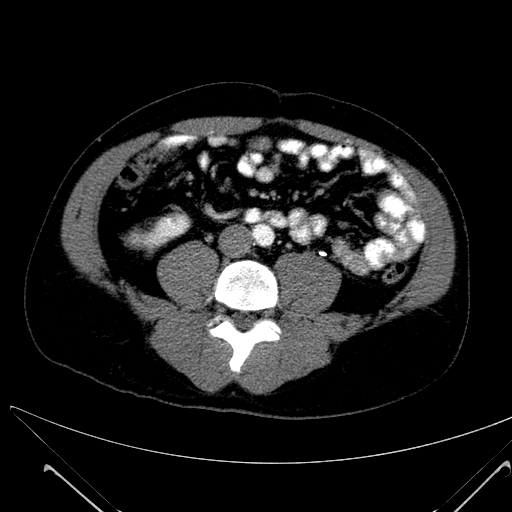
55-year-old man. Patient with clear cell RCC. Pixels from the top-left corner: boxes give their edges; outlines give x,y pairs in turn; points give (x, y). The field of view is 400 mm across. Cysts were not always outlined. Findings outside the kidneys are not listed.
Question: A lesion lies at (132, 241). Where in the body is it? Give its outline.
Answer: Edge of the right renal mass (part 1 of 2), 1.7 × 1.7 cm; outline (135,228,139,229,144,239,143,245,139,248,132,248,127,246,123,238).
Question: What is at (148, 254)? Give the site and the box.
Answer: Edge of the right renal mass (part 2 of 2), 0.7 × 0.5 cm; box (left=145, top=250, right=152, bottom=256).
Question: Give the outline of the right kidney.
Answer: Outline (171,212,184,212,189,216,190,227,156,251,138,249,143,246,145,239,140,230,151,227,158,217).
Axial slice of a contrast-enhanced CT, soft-tissue window (W 300, L 70).